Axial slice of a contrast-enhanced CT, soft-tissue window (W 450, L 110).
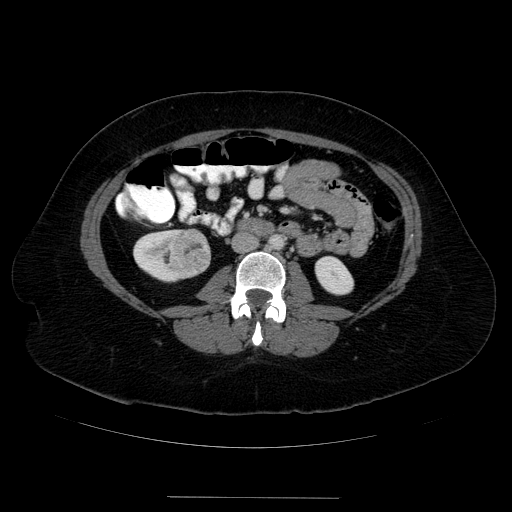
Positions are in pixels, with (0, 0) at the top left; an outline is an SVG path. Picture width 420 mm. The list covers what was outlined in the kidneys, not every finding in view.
The right kidney is seen (mean 210 HU); outline M182 230L167 245L164 260L172 271L186 278L176 282H164L142 270L134 261V244L137 239L155 231Z. The region outlined for the tumor in the lower pole of the right kidney is seen; outline M195 229L200 230L208 241L210 260L208 267L204 272L191 277H184L169 268L165 261V250L167 245L178 233L183 230Z. The picture shows the left kidney, 39 mm in long axis, averaging 220 HU; outline M324 256L337 257L346 266L352 276L354 284L352 291L338 295L327 292L316 278L315 261Z.
Tissue diagnosis of the tumor in the lower pole of the right kidney: renal cell carcinoma of the clear cell type.